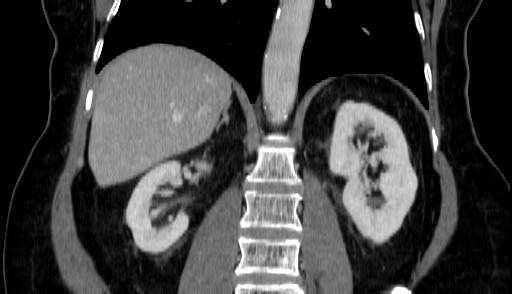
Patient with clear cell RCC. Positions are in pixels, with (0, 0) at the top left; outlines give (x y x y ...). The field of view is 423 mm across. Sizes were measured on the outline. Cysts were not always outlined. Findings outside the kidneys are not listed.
[{"finding": "right kidney", "outline": "(166 161 180 161 184 164 191 161 206 161 211 169 197 184 190 184 185 179 181 187 175 189 178 196 189 194 192 198 190 204 185 208 189 223 180 238 158 254 148 254 137 247 133 241 133 233 126 223 125 210 133 188 142 175)"}, {"finding": "left kidney", "details": "12.4 cm in long axis", "outline": "(346 100 369 103 395 119 406 139 409 160 417 177 417 190 397 232 380 245 364 238 342 201 345 180 329 168 330 140 335 115 340 104)"}]
Coronal reformat of a contrast-enhanced CT, soft-tissue window.